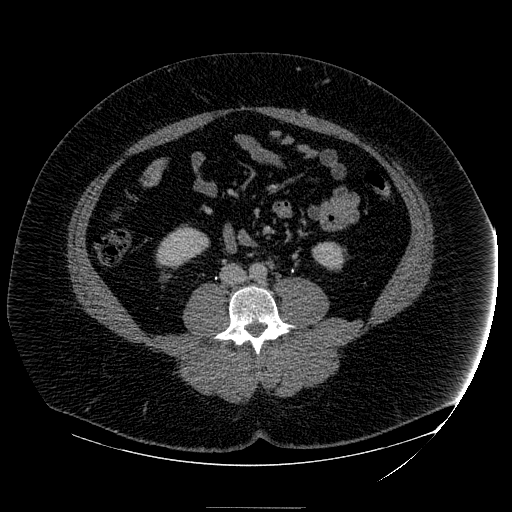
Picture 1: Axial slice of a contrast-enhanced CT, soft-tissue window (W 400, L 90).
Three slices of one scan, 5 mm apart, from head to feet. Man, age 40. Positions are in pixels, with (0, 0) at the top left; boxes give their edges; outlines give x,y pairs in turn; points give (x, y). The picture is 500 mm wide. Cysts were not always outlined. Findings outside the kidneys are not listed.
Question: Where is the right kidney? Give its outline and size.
Answer: Outline (191,227,208,237,209,246,180,266,173,268,157,265,155,255,158,245,174,229), 5.8 × 3.4 cm.
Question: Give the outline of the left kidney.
Answer: Outline (324,241,331,241,339,244,342,247,344,258,344,262,341,269,338,271,330,270,317,263,312,255,312,249,313,247), 3.5 cm in long axis.
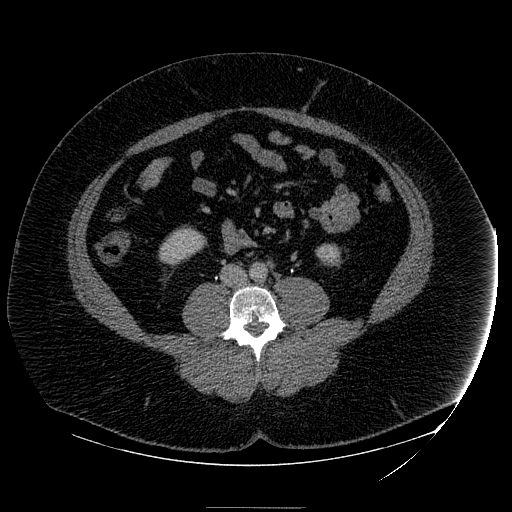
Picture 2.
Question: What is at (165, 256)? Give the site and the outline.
Answer: Right kidney, 5.2 × 3.2 cm; outline (179,227,192,227,206,237,206,246,177,265,171,266,162,263,158,259,158,251,164,237).
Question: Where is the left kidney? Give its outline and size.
Answer: Outline (324,243,336,244,340,249,342,262,338,266,323,265,320,263,315,254,315,249), 3.0 cm in long axis.
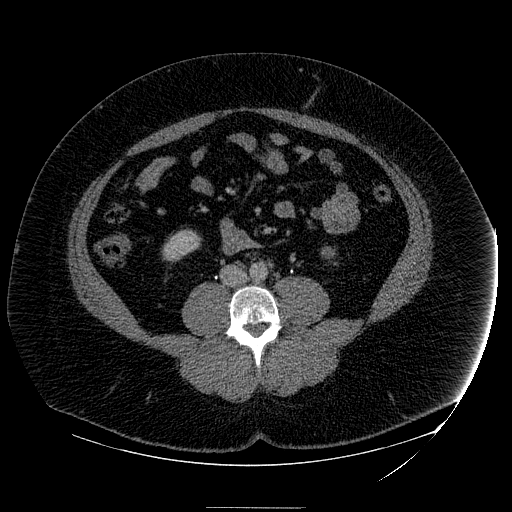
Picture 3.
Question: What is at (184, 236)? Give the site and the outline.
Answer: Right kidney, 4.4 × 2.5 cm; outline (184,229,190,229,196,231,201,237,200,248,194,250,180,259,172,262,162,258,161,248,171,234).
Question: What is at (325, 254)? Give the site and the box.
Answer: Left kidney, 1.2 cm in long axis; box (left=322, top=248, right=334, bottom=257).